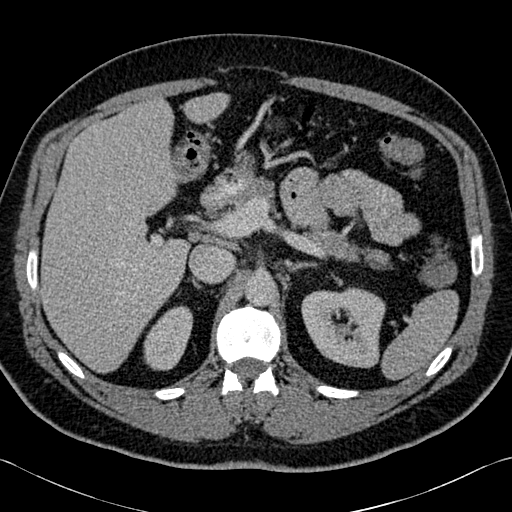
Picture 1: Axial slice of a contrast-enhanced CT, soft-tissue window (W 350, L 50).
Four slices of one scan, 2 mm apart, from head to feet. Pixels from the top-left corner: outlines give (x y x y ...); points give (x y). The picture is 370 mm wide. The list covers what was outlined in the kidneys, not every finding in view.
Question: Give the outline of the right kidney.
Answer: Outline (181 305 188 307 192 313 192 326 180 359 168 369 150 367 144 360 143 351 147 333 166 310), 52 mm in long axis, averaging 95 HU.
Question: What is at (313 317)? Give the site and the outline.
Answer: Left kidney, 71 × 58 mm, about 90 HU; outline (354 287 380 297 385 308 379 330 377 363 366 367 354 366 322 355 313 343 303 320 301 306 305 296 314 292 338 293).
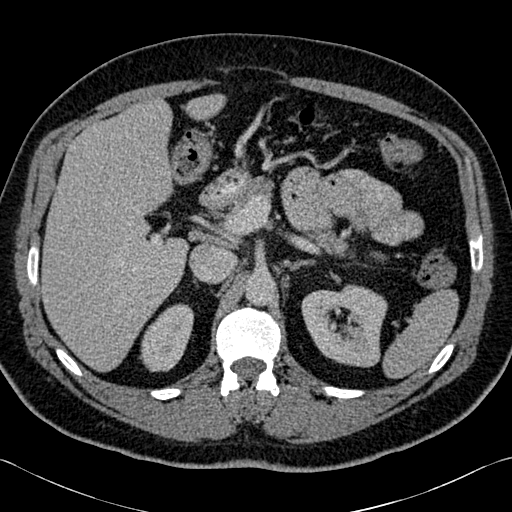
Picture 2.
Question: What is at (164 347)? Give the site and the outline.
Answer: Right kidney, 55 × 32 mm, averaging 95 HU; outline (177 304 187 305 192 310 193 321 182 356 166 371 150 371 141 358 145 332 167 308).
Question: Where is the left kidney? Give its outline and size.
Answer: Outline (348 285 354 285 381 296 386 308 379 332 378 362 373 365 359 366 341 363 324 356 315 345 303 318 301 305 306 295 323 290 340 292), 71 × 58 mm, averaging 90 HU.
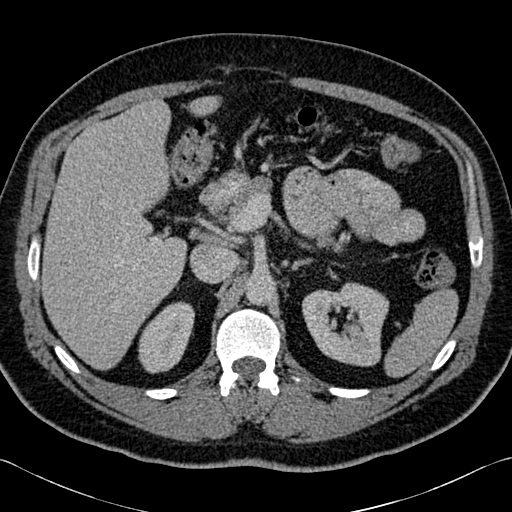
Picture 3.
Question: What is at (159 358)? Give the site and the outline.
Answer: Right kidney, 58 × 34 mm, averaging 95 HU; outline (178 302 188 303 193 309 194 319 181 358 166 371 146 371 139 358 139 341 143 330 166 306).
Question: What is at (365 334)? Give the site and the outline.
Answer: Left kidney, 71 mm in long axis, mean 90 HU; outline (350 282 372 288 384 296 388 306 380 331 379 361 372 365 364 366 341 362 323 354 310 334 303 316 302 303 306 295 321 290 338 292 345 283).
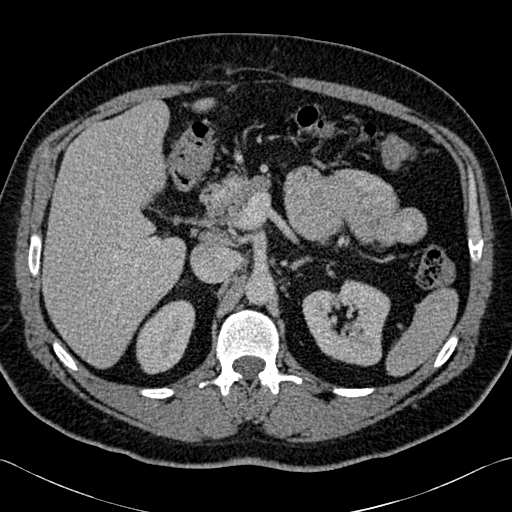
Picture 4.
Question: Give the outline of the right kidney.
Answer: Outline (177 300 189 302 194 309 194 321 182 356 165 371 146 373 136 354 140 329 164 305), 60 × 36 mm, averaging 100 HU.
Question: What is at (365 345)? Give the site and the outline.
Answer: Left kidney, 70 × 60 mm, averaging 90 HU; outline (348 280 373 286 389 300 389 308 381 331 381 356 379 361 362 365 336 359 322 352 305 320 302 305 307 295 319 291 338 293 341 285).